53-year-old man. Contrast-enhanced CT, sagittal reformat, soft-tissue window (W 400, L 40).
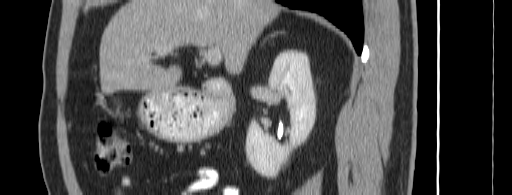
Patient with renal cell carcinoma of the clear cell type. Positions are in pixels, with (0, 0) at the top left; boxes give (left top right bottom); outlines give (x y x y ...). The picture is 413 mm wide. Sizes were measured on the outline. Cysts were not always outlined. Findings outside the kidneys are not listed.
The picture shows the right kidney (part 1 of 2), 6 × 4 mm; box (262 108 268 113). The right kidney (part 2 of 2) is seen (108 × 49 mm); outline (284 50 302 50 307 53 310 60 316 97 316 117 306 141 293 152 286 167 275 178 267 179 259 175 248 163 245 153 247 127 253 118 269 118 271 124 268 131 274 134 280 118 287 126 289 112 284 99 279 104 268 104 259 101 259 96 267 83 276 56).